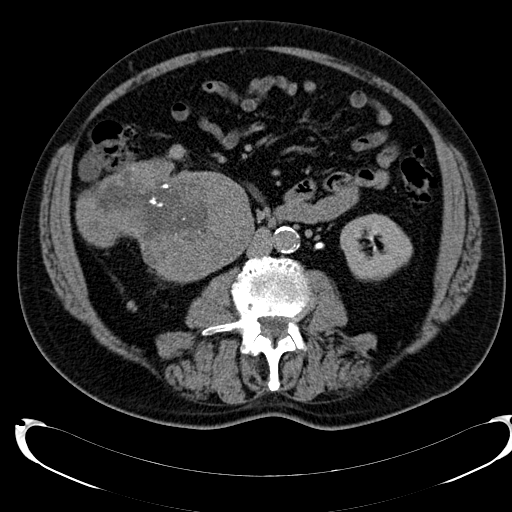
Picture 1: Contrast-enhanced CT (delayed phase), axial slice, soft-tissue window.
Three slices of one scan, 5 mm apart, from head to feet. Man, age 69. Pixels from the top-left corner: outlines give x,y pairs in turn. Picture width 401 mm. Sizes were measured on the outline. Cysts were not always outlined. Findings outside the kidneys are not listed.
Right renal mass: 141 mm in long axis; outline (164,158,173,165,171,174,183,170,213,171,237,182,247,196,254,231,237,258,202,278,189,282,174,282,160,278,147,265,134,237,117,237,108,246,99,246,82,237,76,217,77,201,81,192,94,189,104,177,126,164). Left kidney: 59 mm in long axis; outline (385,215,409,238,412,254,406,264,389,276,379,280,360,280,351,272,340,246,340,234,345,224,359,216).
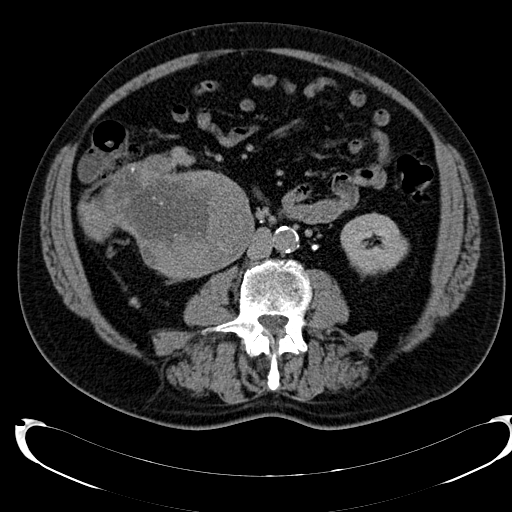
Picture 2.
Right renal mass: 140 × 90 mm; outline (163,154,173,160,176,172,211,170,236,182,248,200,254,230,237,259,199,277,173,281,147,266,135,238,122,229,115,228,102,240,87,237,80,224,78,207,82,200,90,201,101,192,107,175,126,164,142,161,150,155). The left kidney is seen (55 mm in long axis); outline (372,213,386,215,406,239,408,251,389,270,363,276,351,265,341,245,341,232,356,216).
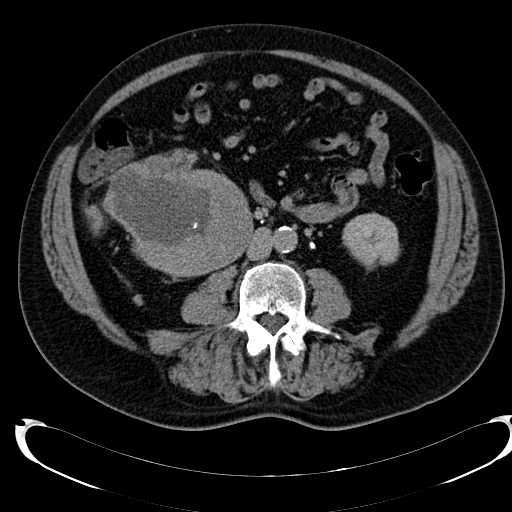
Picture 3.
Right renal mass: 134 × 98 mm; outline (157,154,190,154,192,169,214,170,225,174,246,198,253,228,244,251,237,259,197,276,172,277,137,258,132,250,131,235,109,215,102,211,106,222,99,233,93,233,84,208,92,206,100,208,109,177,125,165). Left kidney: 49 × 44 mm; outline (375,213,388,217,395,224,400,252,393,263,378,264,369,270,351,257,343,244,342,235,346,223,354,216).
Tissue diagnosis of the right renal mass: clear cell RCC.